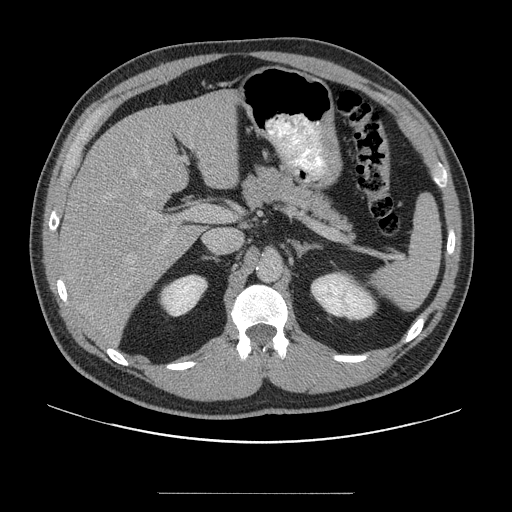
Picture 1: Contrast-enhanced CT, axial slice, soft-tissue window (W 400, L 40).
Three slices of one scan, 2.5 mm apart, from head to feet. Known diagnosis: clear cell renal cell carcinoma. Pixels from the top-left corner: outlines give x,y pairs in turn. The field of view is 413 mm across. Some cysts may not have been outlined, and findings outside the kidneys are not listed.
- Right kidney: 4.3 × 2.9 cm; outline (188,274,196,274,205,277,207,287,202,297,191,310,181,315,173,316,162,308,158,299,163,285)
- Left kidney: 5.8 cm in long axis; outline (329,272,348,272,376,297,377,310,360,320,331,315,312,297,312,281)
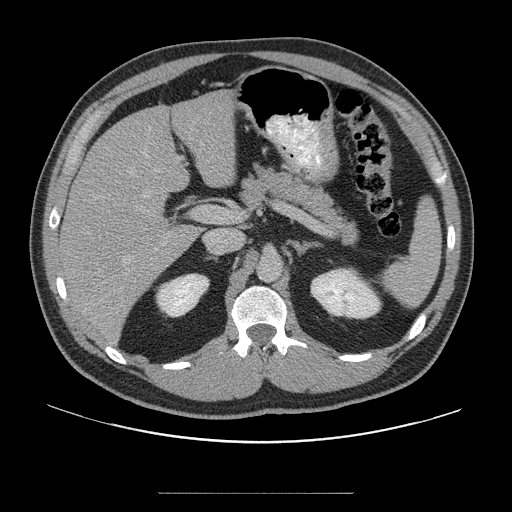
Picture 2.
- Right kidney: 4.8 × 3.1 cm; outline (194,272,208,277,209,284,205,293,190,311,172,317,159,310,155,300,158,285,180,275)
- Left kidney: 6.1 × 4.2 cm; outline (339,267,351,267,374,287,382,303,381,308,374,316,363,319,330,315,311,295,312,279)
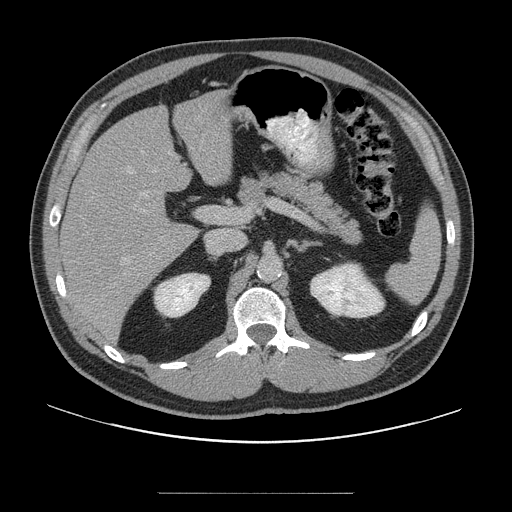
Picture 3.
- Right kidney: 5.1 cm in long axis; outline (186,272,209,275,208,288,190,311,178,317,167,317,155,309,153,290,155,285)
- Left kidney: 6.4 cm in long axis; outline (349,261,359,263,381,292,385,305,377,314,363,318,333,316,311,295,312,277)